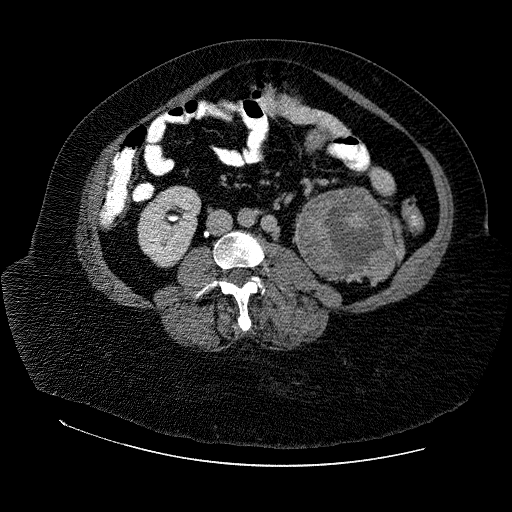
Picture 1: Delayed-phase CT, axial slice, soft-tissue window.
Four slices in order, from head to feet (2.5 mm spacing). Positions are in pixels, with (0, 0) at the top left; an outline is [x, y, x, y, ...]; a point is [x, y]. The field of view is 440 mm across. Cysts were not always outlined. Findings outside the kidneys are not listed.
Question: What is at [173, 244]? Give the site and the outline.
Answer: Right kidney, 7.3 cm in long axis; outline [175, 186, 193, 189, 201, 204, 195, 231, 187, 250, 175, 264, 159, 266, 141, 250, 137, 228, 141, 212, 166, 189].
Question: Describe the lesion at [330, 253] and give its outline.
Answer: Tumor in the left kidney, 9.6 × 8.5 cm; outline [361, 187, 392, 216, 391, 226, 399, 253, 398, 261, 387, 277, 376, 282, 365, 276, 359, 281, 329, 280, 321, 277, 306, 264, 293, 238, 297, 216, 311, 197, 330, 190].
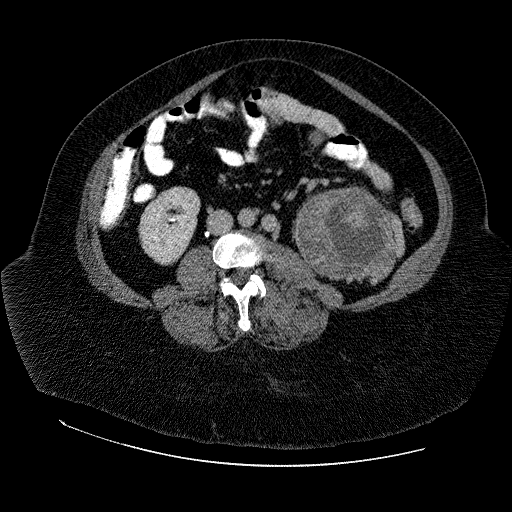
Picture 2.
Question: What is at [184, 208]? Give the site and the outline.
Answer: Right kidney, 7.1 × 4.8 cm; outline [175, 187, 192, 189, 198, 196, 200, 206, 188, 245, 173, 263, 155, 262, 141, 246, 138, 227, 141, 214, 163, 191].
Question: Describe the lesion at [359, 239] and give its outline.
Answer: Tumor in the left kidney, 9.6 × 8.3 cm; outline [360, 187, 366, 189, 394, 214, 392, 231, 395, 241, 398, 246, 398, 255, 387, 277, 378, 281, 365, 277, 360, 281, 355, 279, 348, 282, 344, 278, 337, 280, 320, 276, 301, 256, 293, 235, 298, 210, 310, 196, 331, 189].
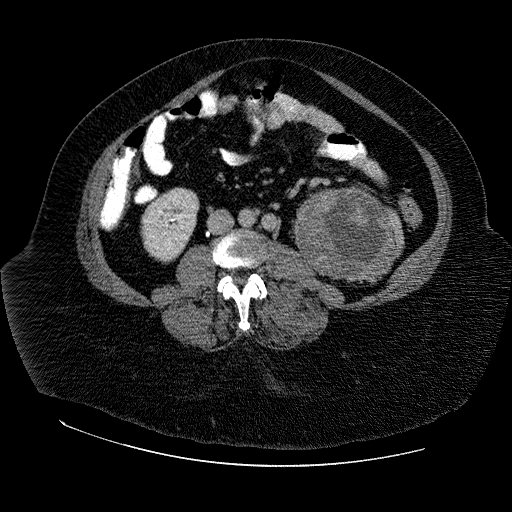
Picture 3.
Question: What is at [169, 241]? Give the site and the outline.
Answer: Right kidney, 6.7 × 4.6 cm; outline [176, 188, 188, 189, 195, 193, 198, 202, 195, 226, 181, 253, 164, 262, 150, 256, 144, 248, 141, 217, 148, 204, 162, 194].
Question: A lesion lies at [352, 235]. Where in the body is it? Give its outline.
Answer: Tumor in the left kidney, 9.6 cm in long axis; outline [356, 186, 365, 189, 394, 210, 393, 235, 399, 252, 387, 273, 377, 278, 349, 281, 343, 277, 321, 275, 306, 263, 295, 243, 293, 226, 297, 209, 311, 194, 323, 189].
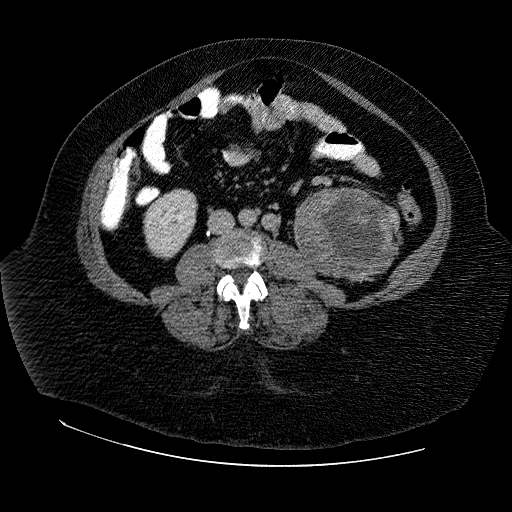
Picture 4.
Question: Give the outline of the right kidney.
Answer: Outline [175, 189, 188, 190, 195, 196, 197, 205, 193, 228, 180, 250, 172, 257, 157, 257, 148, 250, 143, 231, 144, 214, 161, 196], 6.4 × 4.3 cm.
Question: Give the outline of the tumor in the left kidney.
Answer: Outline [326, 188, 358, 188, 394, 210, 396, 223, 393, 239, 397, 250, 385, 272, 361, 281, 352, 281, 346, 277, 325, 276, 306, 263, 295, 241, 293, 224, 296, 209, 309, 194], 9.5 cm in long axis.
Pathology of the tumor in the left kidney: renal cell carcinoma of the clear cell type.